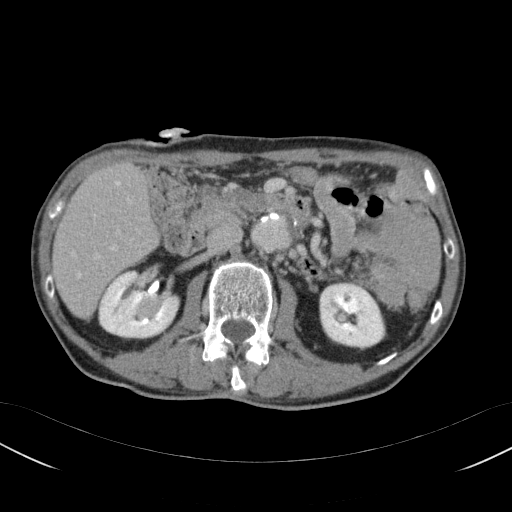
Contrast-enhanced CT, axial slice, soft-tissue window (W 400, L 50).
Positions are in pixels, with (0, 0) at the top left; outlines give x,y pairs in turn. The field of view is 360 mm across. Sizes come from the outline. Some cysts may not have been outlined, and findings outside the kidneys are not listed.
- Right kidney: 59 mm in long axis; outline (133,270,159,280,159,292,167,286,178,296,179,303,176,314,164,331,145,338,127,338,103,329,98,320,100,300,109,285,120,274)
- Region outlined for the mass in the middle part of the right kidney: outline (144,296,150,296,154,298,158,306,154,315,150,317,141,317,136,314,136,305)
- Left kidney: 55 × 42 mm, about 160 HU; outline (349,283,367,290,378,303,383,318,385,334,383,339,370,347,358,348,342,345,327,337,319,315,320,294,326,286)
The mass in the middle part of the right kidney proved to be chromophobe RCC.